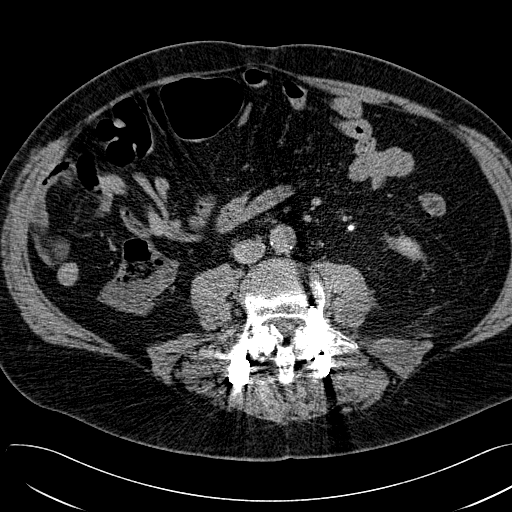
Contrast-enhanced CT (delayed phase), axial slice, soft-tissue window (W 350, L 50).
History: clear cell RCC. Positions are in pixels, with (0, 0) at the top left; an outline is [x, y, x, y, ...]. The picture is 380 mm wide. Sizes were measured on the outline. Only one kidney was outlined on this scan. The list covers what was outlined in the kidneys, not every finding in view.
- Left kidney: 2.7 × 1.4 cm, mean 70 HU; outline [400, 235, 403, 235, 415, 240, 419, 246, 424, 257, 424, 259, 412, 260, 401, 255, 391, 247, 391, 243, 393, 239]